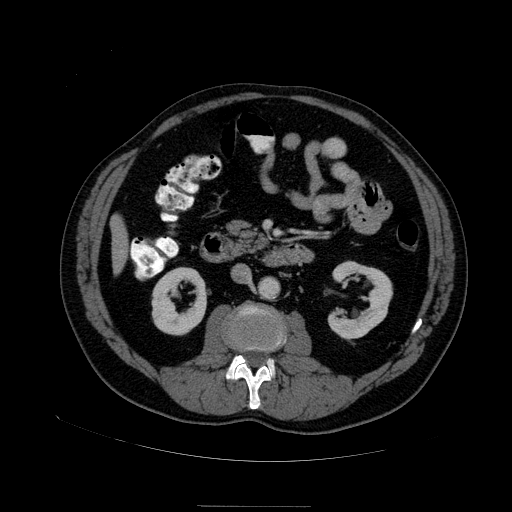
Picture 1: Contrast-enhanced CT, axial slice, soft-tissue window (W 450, L 110).
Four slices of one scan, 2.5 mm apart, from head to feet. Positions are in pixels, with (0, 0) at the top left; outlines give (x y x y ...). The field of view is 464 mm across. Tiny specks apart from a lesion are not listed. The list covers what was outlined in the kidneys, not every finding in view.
- Right kidney: 64 × 51 mm; outline (177 267 188 267 199 272 204 281 206 306 203 318 188 333 165 333 156 328 152 320 153 288 166 272)
- Left kidney: outline (347 261 384 272 391 281 393 292 385 319 363 337 351 339 341 338 329 328 328 315 337 307 346 310 349 319 353 310 365 309 369 303 359 296 367 295 372 286 365 285 367 279 361 275 357 281 348 281 345 288 334 281 332 274 334 267)
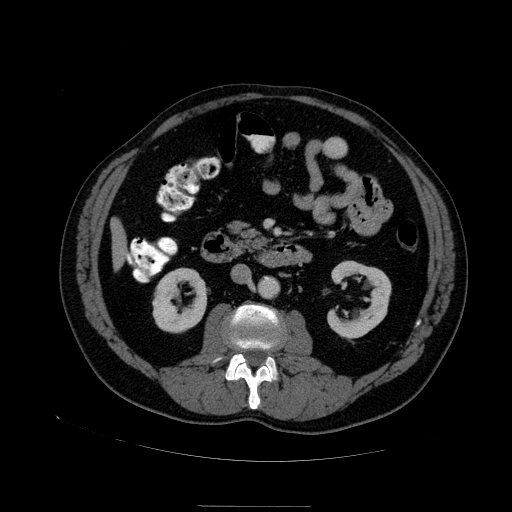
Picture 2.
- Right kidney: 62 × 51 mm; outline (181 267 198 272 204 281 207 299 204 314 199 323 184 332 171 333 158 328 152 315 154 291 167 273)
- Left kidney: outline (348 260 380 269 391 283 386 315 374 328 356 338 339 336 330 328 326 317 328 310 336 305 339 316 343 317 342 310 346 310 350 319 354 310 366 308 369 304 362 299 369 296 372 289 363 288 365 276 358 281 352 275 344 278 347 285 343 290 332 280 331 273 334 266)
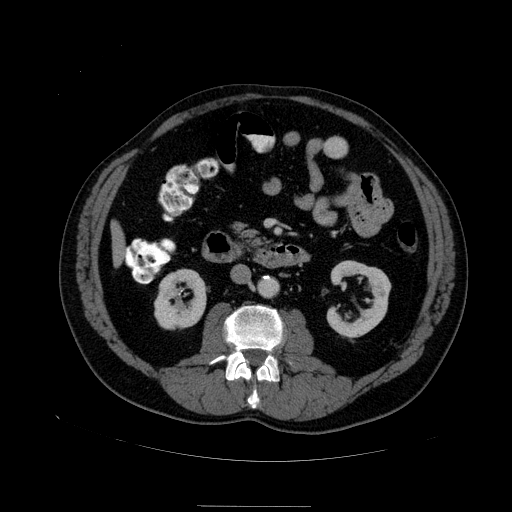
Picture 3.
- Right kidney: 60 × 49 mm; outline (184 268 197 272 205 287 206 302 203 315 196 323 186 328 172 330 162 328 154 316 153 304 161 280 169 273)
- Left kidney: outline (346 260 361 262 380 269 386 273 391 284 384 317 367 333 354 338 339 335 331 328 326 318 329 306 338 304 339 313 343 315 346 312 351 314 349 320 352 321 359 315 357 305 366 308 369 305 363 299 372 298 371 292 365 289 368 280 365 276 360 281 357 275 344 277 344 280 347 284 345 290 332 283 330 277 332 269 339 262)
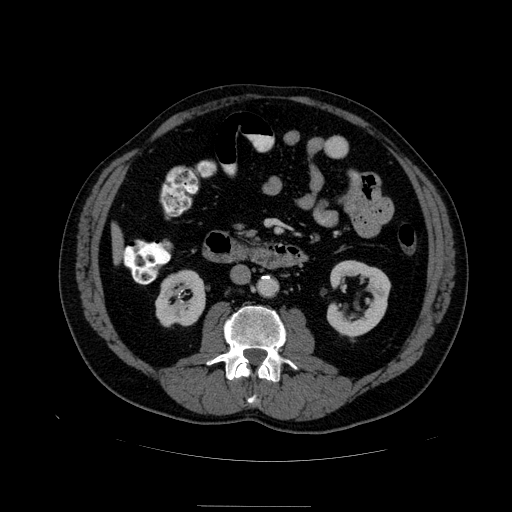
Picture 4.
- Right kidney: 58 × 47 mm; outline (182 270 197 273 203 281 205 295 204 309 199 319 187 326 177 323 169 327 163 326 155 313 155 301 160 292 161 282 167 276)
- Left kidney: outline (346 260 363 262 380 269 391 284 386 311 380 322 366 333 354 337 340 334 329 324 326 317 328 306 333 301 347 305 345 310 348 314 359 315 362 312 355 309 354 300 357 300 360 308 364 310 368 306 365 298 372 297 371 293 365 289 367 279 362 281 358 275 346 277 344 280 347 286 345 292 338 287 332 288 329 278 330 272 334 265)